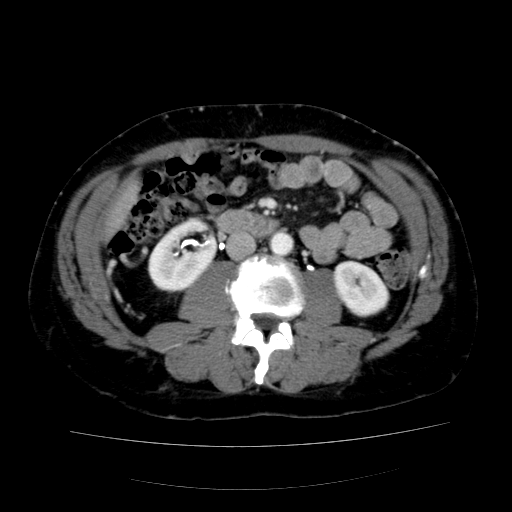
Picture 1: Contrast-enhanced CT, axial slice, soft-tissue window (W 300, L 70).
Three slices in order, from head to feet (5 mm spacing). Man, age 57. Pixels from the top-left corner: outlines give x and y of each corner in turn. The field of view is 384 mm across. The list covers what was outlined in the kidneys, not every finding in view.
| Finding | Details | Position |
|---|---|---|
| Right kidney | 6.2 cm in long axis | <outline>190 217 206 222 213 232 216 248 211 262 182 291 169 292 156 288 148 273 148 260 159 239 169 228</outline> |
| Left kidney | 4.9 × 3.5 cm, averaging 155 HU | <outline>344 261 354 261 372 268 388 291 389 298 385 308 367 316 351 313 337 292 334 279 335 266</outline> |
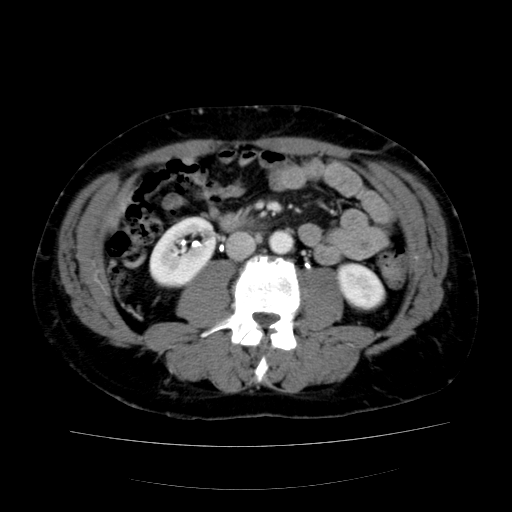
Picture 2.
| Finding | Details | Position |
|---|---|---|
| Right kidney | 6.2 × 4.0 cm | <outline>191 216 211 222 215 233 215 247 206 265 181 287 170 288 156 284 149 272 149 259 163 232 180 219</outline> |
| Left kidney | 4.4 × 3.1 cm, mean 160 HU | <outline>344 263 356 263 374 271 382 283 386 296 383 303 375 309 368 311 361 311 351 307 346 302 340 290 337 278 337 267</outline> |
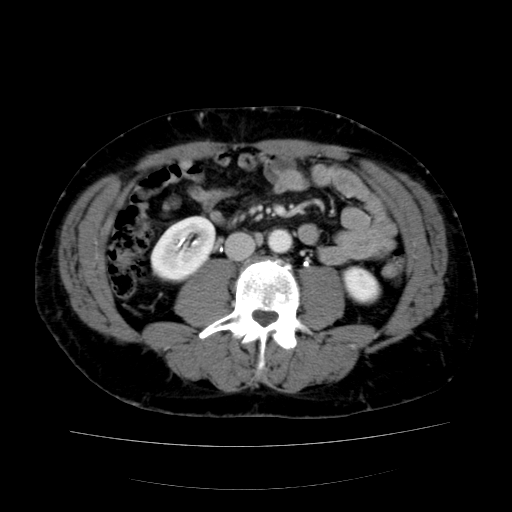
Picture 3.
| Finding | Details | Position |
|---|---|---|
| Right kidney | 5.8 × 3.8 cm | <outline>190 216 209 219 214 226 215 238 207 260 182 281 165 281 156 277 151 268 150 255 164 230</outline> |
| Left kidney | 3.4 cm in long axis | <outline>350 266 358 266 370 271 375 276 379 284 380 294 379 297 375 302 369 304 357 303 350 299 345 290 342 278 342 272 343 269</outline> |